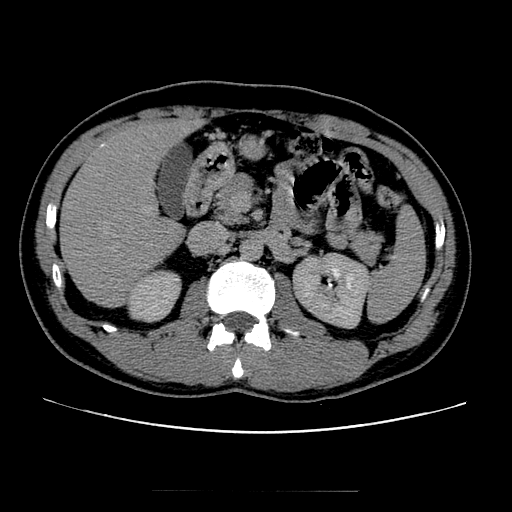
Picture 1: Delayed-phase CT, axial slice, soft-tissue window.
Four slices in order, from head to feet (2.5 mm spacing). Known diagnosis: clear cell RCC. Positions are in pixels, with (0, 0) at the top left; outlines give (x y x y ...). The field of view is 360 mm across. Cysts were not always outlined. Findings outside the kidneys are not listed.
FINDINGS:
1. The picture shows the right kidney, 45 mm in long axis; outline (161 269 179 275 181 285 178 297 164 318 148 322 129 317 126 306 129 293 141 277).
2. The left kidney is seen (61 × 52 mm); outline (337 253 366 267 369 284 361 317 355 327 347 329 322 321 296 299 292 274 296 264 305 256).
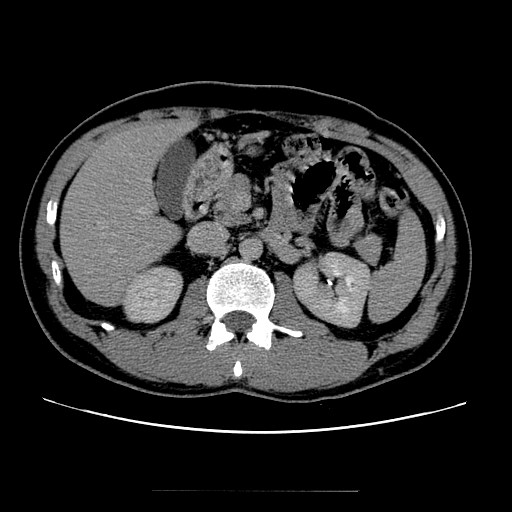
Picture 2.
FINDINGS:
1. Right kidney: 50 × 37 mm; outline (159 264 180 271 182 286 170 314 152 323 133 322 126 319 122 302 135 274).
2. The left kidney is seen (58 × 51 mm); outline (327 252 337 252 366 263 370 275 361 319 356 326 347 327 327 322 311 314 294 291 293 276 301 263).
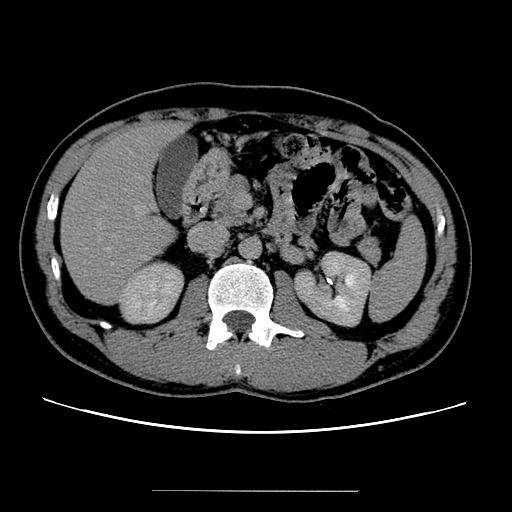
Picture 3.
FINDINGS:
1. Right kidney: 53 mm in long axis; outline (157 260 174 264 182 273 183 284 170 314 154 323 131 323 120 314 118 299 128 277 146 264).
2. The picture shows the left kidney, 57 mm in long axis; outline (335 251 363 260 369 267 370 285 362 316 353 326 339 325 312 313 295 291 295 273 305 268 315 272 315 264 327 252).
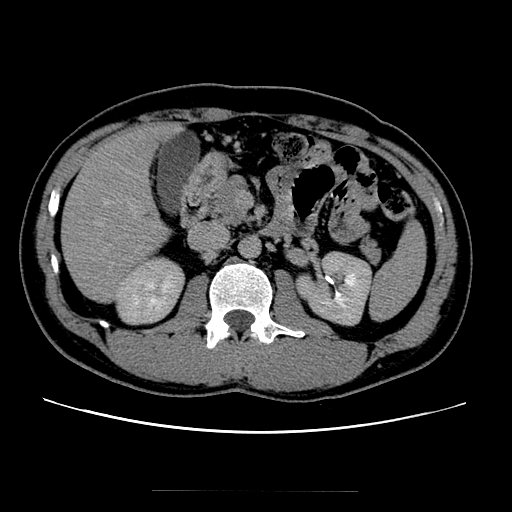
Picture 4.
FINDINGS:
1. The right kidney is seen (57 × 41 mm); outline (157 256 178 263 185 276 185 283 169 314 152 323 129 324 120 319 115 306 115 295 119 284 129 271 144 261).
2. The left kidney is seen (55 × 50 mm); outline (333 251 346 253 365 261 371 271 370 286 361 319 353 325 335 323 320 317 301 298 296 289 295 279 298 274 304 272 314 274 315 264 324 254).